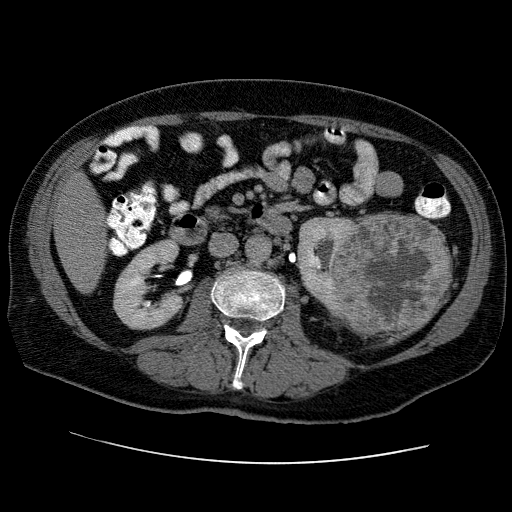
Picture 1: Axial slice of a contrast-enhanced CT (delayed phase), soft-tissue window (W 450, L 110).
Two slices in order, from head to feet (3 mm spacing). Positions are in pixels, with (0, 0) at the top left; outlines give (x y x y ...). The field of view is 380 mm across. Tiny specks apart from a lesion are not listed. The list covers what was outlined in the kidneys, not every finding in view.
[{"finding": "right kidney", "details": "7.2 cm in long axis, mean 155 HU", "outline": "(161 240 172 240 178 248 173 267 161 271 158 266 154 266 153 273 162 276 147 278 149 284 155 287 146 294 145 299 155 302 165 293 179 289 182 306 158 326 132 328 119 319 113 308 116 281 139 251)"}, {"finding": "left kidney", "outline": "(313 217 342 217 353 221 351 229 335 240 328 265 332 313 302 284 296 263 300 226)"}, {"finding": "mass in the left kidney", "details": "10.2 cm in long axis, about 75 HU", "outline": "(395 212 416 215 437 225 445 235 452 261 452 281 439 309 422 327 410 333 381 331 372 335 361 334 333 314 328 273 336 240 365 215)"}]
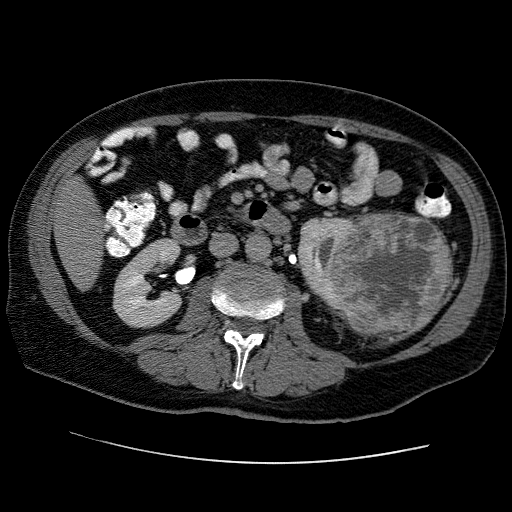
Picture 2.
[{"finding": "right kidney", "details": "7.2 × 5.2 cm, mean 160 HU", "outline": "(172 239 179 247 179 254 163 272 167 277 160 277 155 272 146 275 152 287 146 297 154 300 163 291 175 288 181 303 176 312 158 324 146 327 131 326 118 317 113 308 116 278 140 250 156 240)"}, {"finding": "left kidney", "details": "averaging 140 HU", "outline": "(315 217 347 218 351 222 351 227 335 239 325 265 330 306 310 291 302 275 297 257 301 227 306 221)"}, {"finding": "mass in the left kidney", "details": "10.0 cm in long axis, averaging 70 HU", "outline": "(399 212 419 216 437 225 445 237 452 258 452 281 439 311 428 323 412 333 384 331 364 335 350 328 339 310 331 307 326 273 330 253 335 239 351 227 352 221 364 214)"}]
The mass in the left kidney proved to be clear cell RCC.